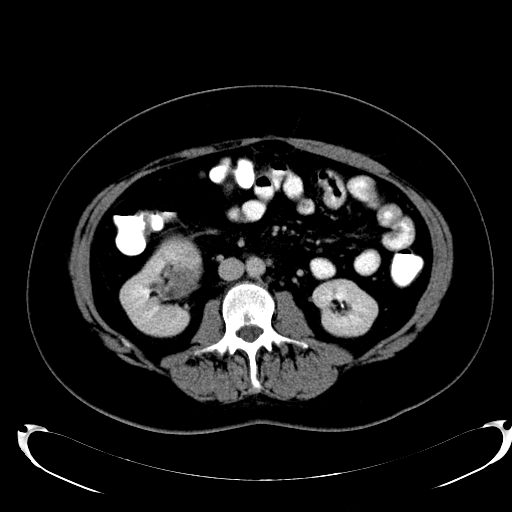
Contrast-enhanced CT, axial slice, soft-tissue window.
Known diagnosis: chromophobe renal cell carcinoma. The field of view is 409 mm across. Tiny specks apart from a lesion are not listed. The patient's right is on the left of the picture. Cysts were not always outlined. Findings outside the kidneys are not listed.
The picture shows the right kidney. The edge of the mass in the right kidney is seen (52 × 30 mm). Left kidney: 55 × 45 mm.